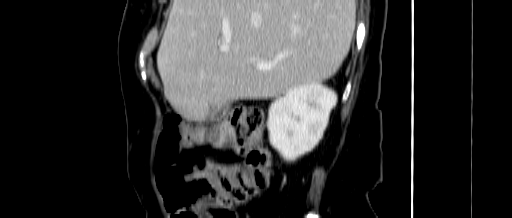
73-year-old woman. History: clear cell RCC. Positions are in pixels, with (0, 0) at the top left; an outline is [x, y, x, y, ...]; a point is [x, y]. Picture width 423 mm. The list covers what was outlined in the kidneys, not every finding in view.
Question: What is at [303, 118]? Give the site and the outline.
Answer: Right kidney, 7.2 × 5.0 cm, mean 170 HU; outline [319, 82, 335, 91, 337, 97, 329, 112, 327, 126, 315, 147, 292, 162, 287, 162, 272, 147, 267, 122, 271, 103, 283, 96, 289, 88].
Contrast-enhanced CT, sagittal reformat, soft-tissue window (W 300, L 70).